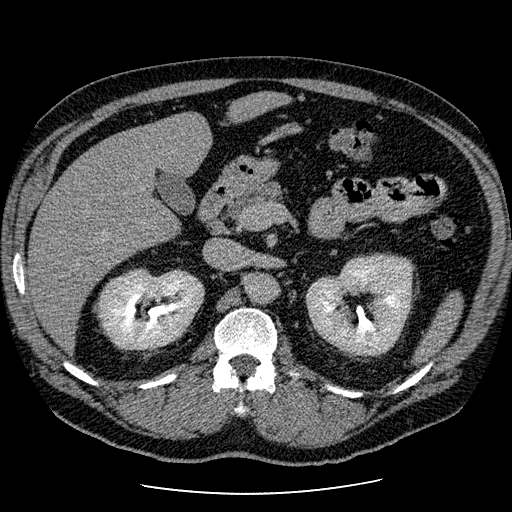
Picture 1: Contrast-enhanced CT (delayed phase), axial slice, soft-tissue window (W 360, L 60).
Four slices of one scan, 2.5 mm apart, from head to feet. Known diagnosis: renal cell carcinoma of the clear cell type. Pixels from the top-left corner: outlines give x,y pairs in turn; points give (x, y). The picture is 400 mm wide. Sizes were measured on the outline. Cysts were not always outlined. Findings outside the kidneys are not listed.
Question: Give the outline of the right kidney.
Answer: Outline (134,268,145,268,154,276,178,269,201,280,204,298,191,323,177,340,154,349,121,349,114,347,104,334,96,313,99,294,109,278), 8.8 × 6.5 cm.
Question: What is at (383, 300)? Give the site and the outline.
Answer: Left kidney, 9.3 × 7.4 cm, averaging 140 HU; outline (377,252,407,257,415,267,412,276,412,304,395,344,388,351,376,356,349,355,326,342,313,328,305,301,306,292,313,282,323,276,338,275,349,259,358,255).
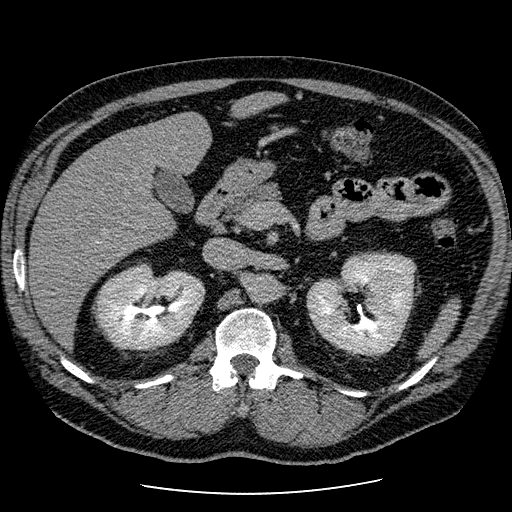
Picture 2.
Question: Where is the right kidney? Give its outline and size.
Answer: Outline (140,262,150,264,154,276,179,270,200,278,204,287,204,299,185,332,168,345,147,350,120,349,112,346,98,326,95,301,99,289,109,277), 8.9 × 6.9 cm.
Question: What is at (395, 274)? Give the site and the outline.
Answer: Left kidney, 9.3 × 7.7 cm, mean 135 HU; outline (362,252,397,253,410,258,416,266,412,307,400,337,394,347,378,356,352,355,331,345,316,329,306,306,306,295,313,282,320,278,339,276,346,259).
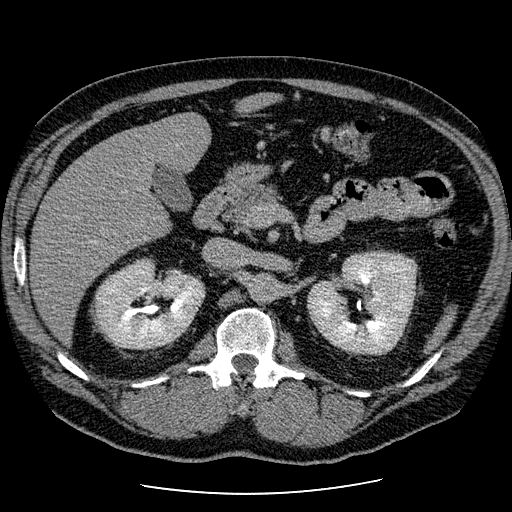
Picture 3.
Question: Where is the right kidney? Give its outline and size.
Answer: Outline (150,257,155,259,157,275,160,273,163,276,164,272,176,269,201,279,204,285,204,299,187,330,170,344,146,349,115,347,105,339,94,323,93,300,99,284,106,276,137,258), 9.2 × 7.2 cm.
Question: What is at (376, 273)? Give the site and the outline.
Answer: Left kidney, 9.5 × 7.9 cm; outline (383,250,399,252,414,258,418,271,413,307,401,337,390,351,377,355,349,353,332,345,311,322,307,308,309,291,315,283,339,275,349,255).
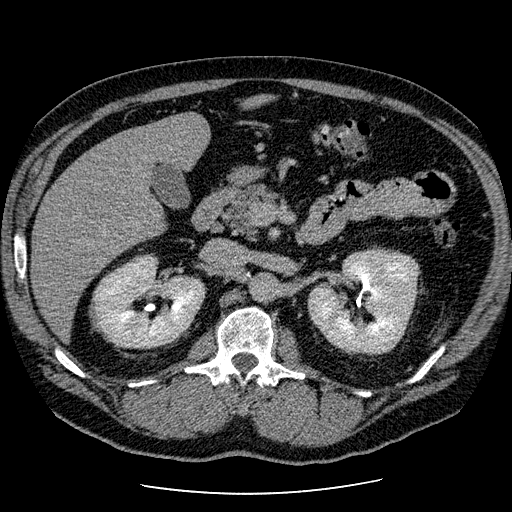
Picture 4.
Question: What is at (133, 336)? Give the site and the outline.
Answer: Right kidney, 9.3 × 7.5 cm; outline (154,253,158,261,157,275,166,269,175,269,182,274,201,279,205,289,201,306,188,329,172,343,149,348,115,347,92,322,91,301,100,279,138,254).
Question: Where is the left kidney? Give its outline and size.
Answer: Outline (381,248,411,255,419,265,417,294,404,333,396,346,383,353,349,353,331,345,310,318,307,301,311,289,329,276,340,272,343,261,352,252), 9.5 × 8.1 cm.